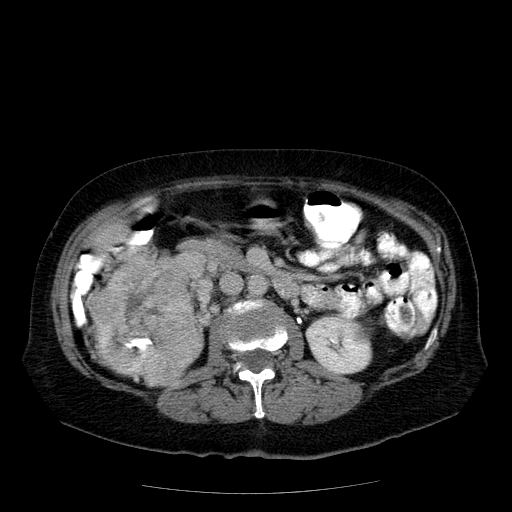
Picture 1: Contrast-enhanced CT (delayed phase), axial slice, soft-tissue window (W 400, L 90).
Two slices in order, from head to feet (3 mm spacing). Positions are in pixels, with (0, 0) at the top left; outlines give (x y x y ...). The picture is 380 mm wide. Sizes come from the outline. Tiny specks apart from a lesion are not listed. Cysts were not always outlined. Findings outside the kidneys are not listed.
The picture shows the right kidney, 43 × 32 mm; outline (100 332 105 332 112 337 115 335 121 339 150 340 152 347 147 359 148 366 140 374 129 375 111 369 106 365 99 349 98 340). The picture shows a right renal mass, 104 × 80 mm; outline (148 248 158 257 172 257 189 275 193 314 203 339 198 357 172 385 148 385 141 375 149 365 152 342 145 338 122 338 115 335 112 337 104 331 100 332 97 341 96 326 87 305 90 295 105 285 124 254). The picture shows the left kidney, 53 mm in long axis; outline (338 315 357 321 357 340 369 341 371 356 368 365 352 373 335 373 322 366 312 354 306 337 306 330 311 322 323 316). The edge of the cyst in the left kidney is seen (17 × 13 mm); outline (368 320 372 324 373 331 371 338 367 341 361 341 357 339 358 321).
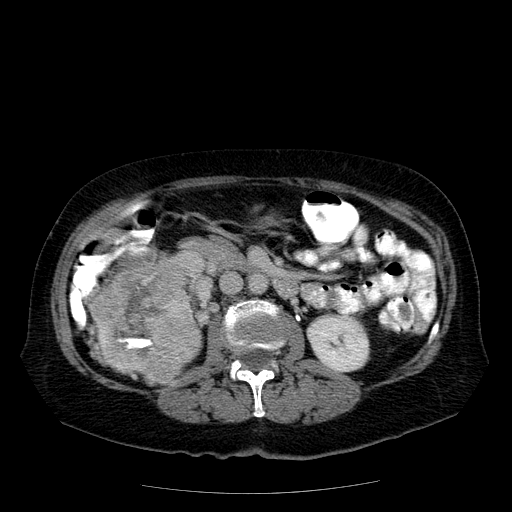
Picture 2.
The right kidney is seen (45 × 32 mm); outline (104 329 150 340 152 347 147 354 146 368 140 373 132 371 123 373 109 366 102 355 98 342 98 331). A right renal mass is seen (101 × 77 mm); outline (150 249 159 258 170 258 189 278 187 290 191 297 192 314 201 336 201 346 196 356 167 384 150 383 142 374 147 368 148 354 153 347 151 340 105 328 98 330 88 306 90 296 108 282 118 261). The picture shows the left kidney, 51 mm in long axis; outline (326 314 344 316 360 322 368 342 366 363 350 371 337 371 324 365 315 356 307 338 306 330 310 322).
Tissue diagnosis of the right renal mass: clear cell RCC.